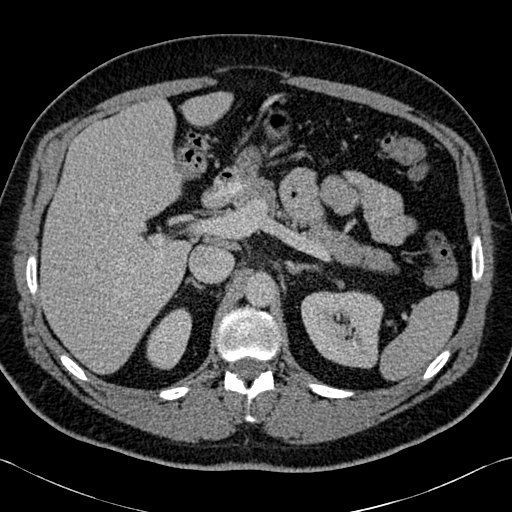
Contrast-enhanced CT, axial slice, soft-tissue window (W 350, L 50).
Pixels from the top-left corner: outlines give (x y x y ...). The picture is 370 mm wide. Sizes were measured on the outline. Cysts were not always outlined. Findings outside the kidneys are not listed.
Right kidney: 4.8 × 2.8 cm, averaging 100 HU; outline (185 308 191 317 191 328 184 352 169 368 153 365 146 354 150 334 167 313). The left kidney is seen (7.0 cm in long axis, mean 90 HU); outline (354 291 371 295 381 302 383 309 378 330 377 360 373 366 345 365 319 353 302 320 301 304 306 296 319 292).